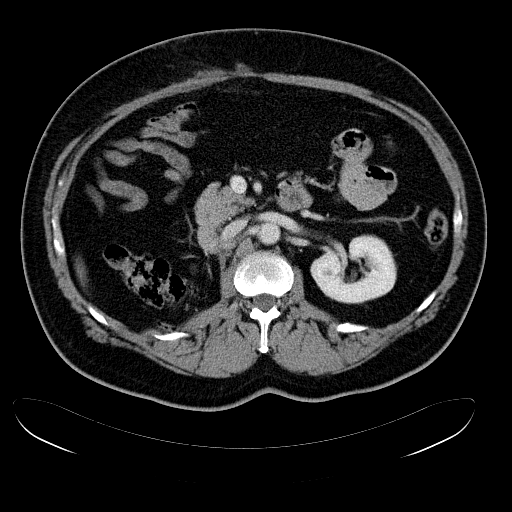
TECHNIQUE: Contrast-enhanced CT (venous phase), axial slice, soft-tissue window.
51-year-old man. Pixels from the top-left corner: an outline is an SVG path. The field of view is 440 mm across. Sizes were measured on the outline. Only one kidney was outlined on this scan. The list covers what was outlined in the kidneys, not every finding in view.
FINDINGS: The picture shows the left kidney, 75 mm in long axis; outline M372 235L387 244L394 259L396 276L393 287L379 297L359 303L340 302L326 296L312 277L310 269L315 258L340 244L347 251L354 237Z.